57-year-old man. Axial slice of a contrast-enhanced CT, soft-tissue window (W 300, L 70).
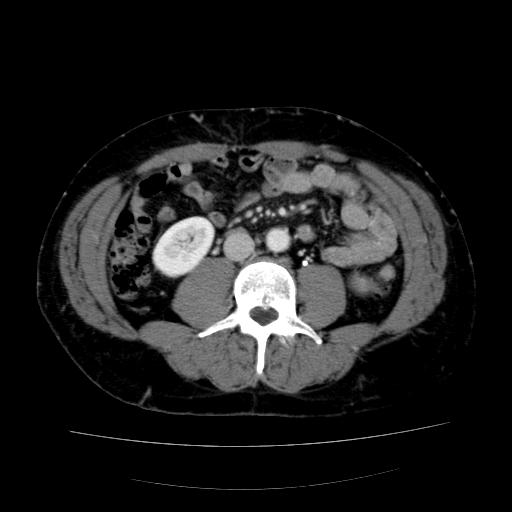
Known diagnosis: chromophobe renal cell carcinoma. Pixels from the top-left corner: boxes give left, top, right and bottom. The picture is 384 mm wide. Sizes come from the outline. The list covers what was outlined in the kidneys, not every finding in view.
FINDINGS:
1. The picture shows the right kidney, 5.5 × 3.6 cm, about 165 HU; <box>152 216 214 278</box>.
2. Left kidney: 2.1 × 1.7 cm, averaging 50 HU; <box>347 271 369 296</box>.